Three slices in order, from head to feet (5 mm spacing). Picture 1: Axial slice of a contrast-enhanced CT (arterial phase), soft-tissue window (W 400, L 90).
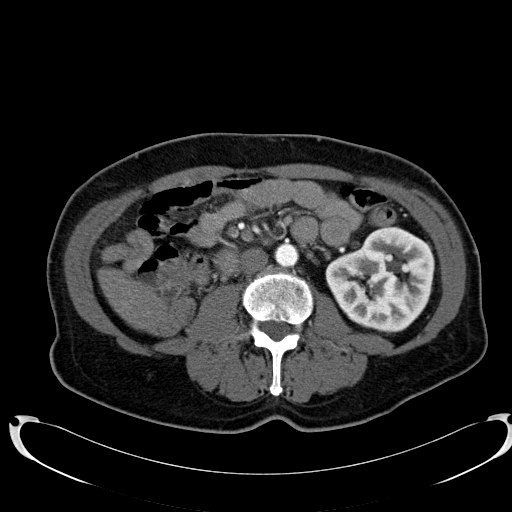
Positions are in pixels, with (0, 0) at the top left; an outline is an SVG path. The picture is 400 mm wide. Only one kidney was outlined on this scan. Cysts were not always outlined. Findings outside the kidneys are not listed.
The picture shows the left kidney, 87 × 82 mm; outline M395 227L410 232L428 244L434 259L431 289L426 304L412 323L398 331L378 330L349 319L325 278L329 262L359 249L368 234L378 228Z.
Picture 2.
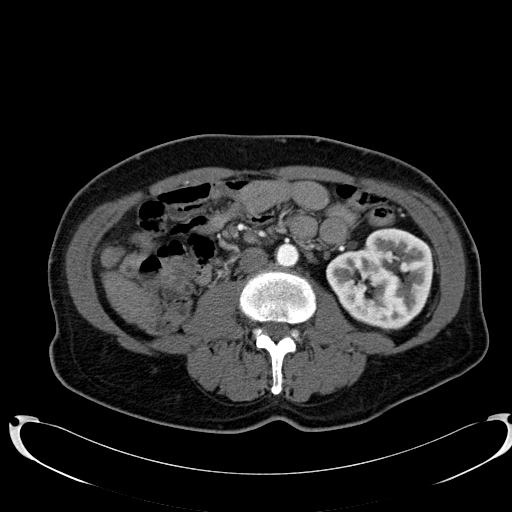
Left kidney: 85 mm in long axis; outline M381 228L402 229L419 237L429 246L432 259L430 288L420 312L408 323L394 329L382 328L353 318L338 300L325 273L330 260L344 252L363 248L367 236Z.
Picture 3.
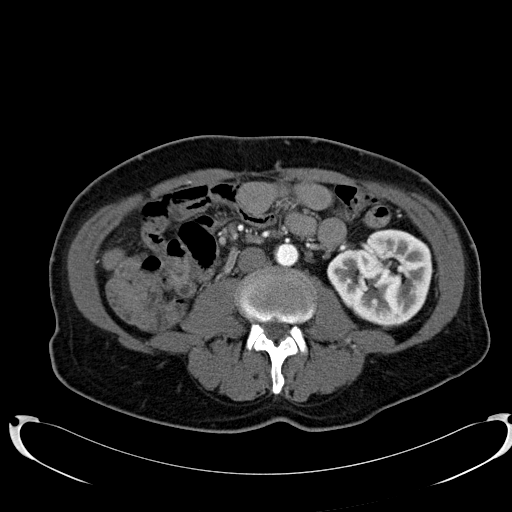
The left kidney is seen (83 × 76 mm); outline M383 229L402 230L413 235L427 245L431 258V276L420 309L406 322L396 325L374 323L357 316L341 298L327 274L328 264L336 255L360 248L372 232Z.